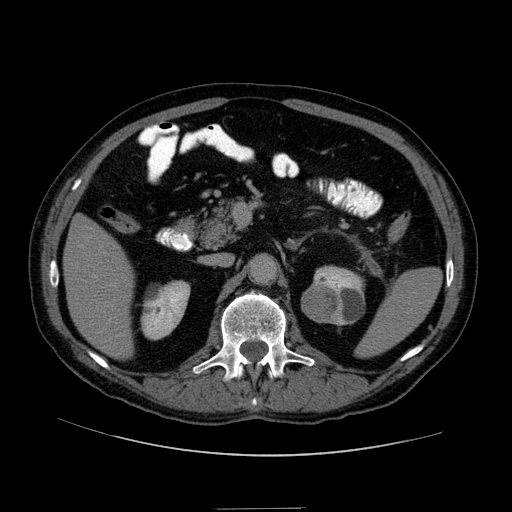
Picture 1: Contrast-enhanced CT, axial slice, soft-tissue window.
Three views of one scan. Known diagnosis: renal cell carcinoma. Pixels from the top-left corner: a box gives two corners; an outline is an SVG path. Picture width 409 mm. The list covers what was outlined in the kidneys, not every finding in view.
- Edge of the cyst in the upper pole of the right kidney: 18 × 12 mm; outline M155 283L161 285L156 299H144L147 287L149 285Z
- Right kidney: 56 mm in long axis; outline M172 280L189 283L190 296L176 328L161 339L146 338L140 329L143 300L156 299L162 285Z
- Mass in the upper pole of the left kidney (part 1 of 2): 4 mm in long axis; box x1=320 y1=277 x2=324 y2=281
- Mass in the upper pole of the left kidney (part 2 of 2): 53 × 32 mm; outline M314 284L330 285L338 290L351 288L360 293L364 311L356 320L347 321L340 317L331 323H320L301 311L300 299L302 292Z
- Left kidney (part 1 of 2): outline M332 265L358 273L364 281V301L360 292L352 287L339 289L330 284H312L315 269Z
- Left kidney (part 2 of 2): outline M340 317L346 322L355 321L353 323L340 326L332 323Z
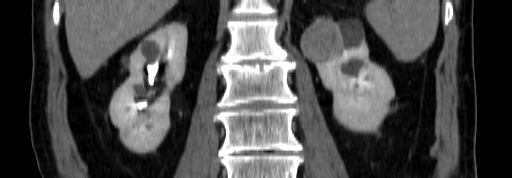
Picture 2: Contrast-enhanced CT, coronal reformat, soft-tissue window (W 450, L 110).
- Right kidney: outline M167 22H183L187 29L185 71L170 97V127L155 152H132L121 143L117 129L111 121L108 107L111 97L128 76L127 67L131 61V53L140 41L146 61L155 62L162 54L155 41L145 40L143 37L159 25Z
- Cyst in the upper pole of the right kidney: 20 × 15 mm; outline M142 41H154L161 50V54L155 61H146L141 48Z
- Mass in the upper pole of the left kidney: 53 mm in long axis; outline M316 16H327L335 22L356 19L361 23L364 38L354 49L343 50L337 58L330 61H310L305 58L300 47L301 35Z
- Left renal cyst: 18 × 15 mm; outline M350 59L360 60L361 65L357 77H349L343 74L341 69L342 63Z
- Left kidney: outline M361 41L367 44L370 58L382 66L390 75L394 88V96L389 104L391 111L375 133H360L339 124L333 114L330 91L322 83L315 65L317 62H329L337 59L343 50H355L360 46Z
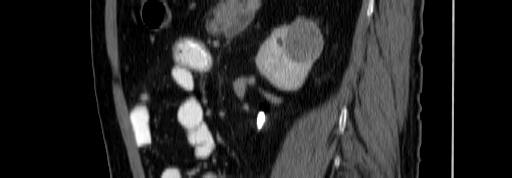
Picture 3: Sagittal reformat of a contrast-enhanced CT, soft-tissue window (W 450, L 110).
- Left kidney: outline M279 25L286 26L284 39L277 37L276 41L283 47L287 58L292 62L313 63L297 90H280L272 86L255 65L254 57L272 28Z
- Mass in the upper pole of the left kidney: 39 mm in long axis; outline M297 16H304L315 22L322 35V49L318 58L314 61H291L285 56L283 47L277 42V38L284 39L287 26Z
Whole mass in the upper pole of the left kidney: 53 × 36 mm across and 38 mm from top to bottom; volume about 31 mL.